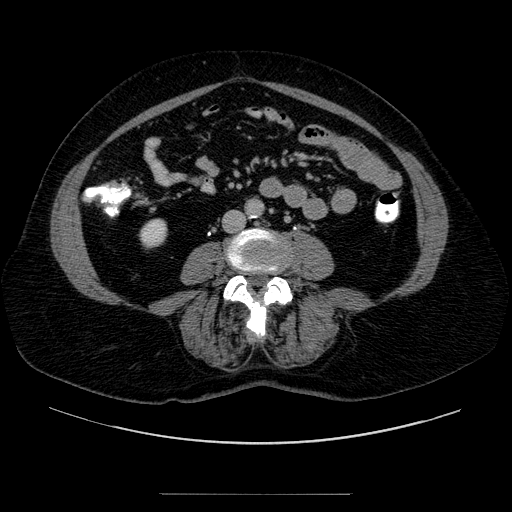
Picture 1: Contrast-enhanced CT (delayed phase), axial slice, soft-tissue window (W 400, L 90).
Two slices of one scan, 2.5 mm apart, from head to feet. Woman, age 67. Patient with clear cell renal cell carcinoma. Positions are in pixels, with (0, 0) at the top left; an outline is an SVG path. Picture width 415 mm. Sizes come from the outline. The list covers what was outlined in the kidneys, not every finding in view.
[{"finding": "right kidney", "details": "30 mm in long axis, averaging 140 HU", "outline": "M154 218H161L165 220L167 224V236L166 241L159 246L148 250H145L138 235L143 224L148 220Z"}]
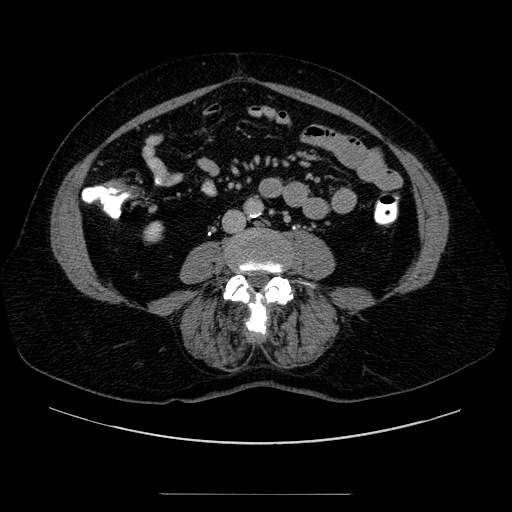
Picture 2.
[{"finding": "right kidney", "details": "21 × 17 mm, averaging 110 HU", "outline": "M154 221H159L163 227L162 238L158 241L149 243L144 241L143 231L145 227Z"}]